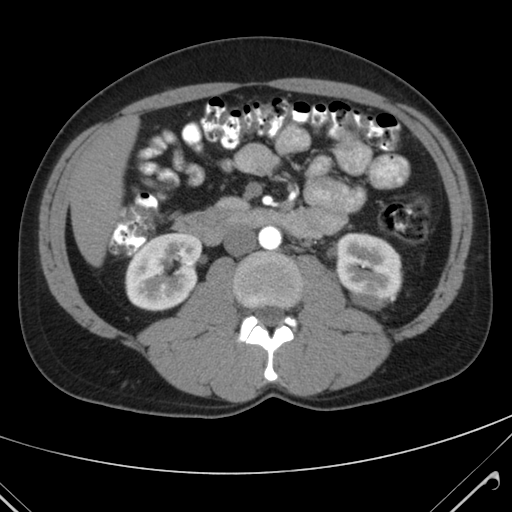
Picture 1: Contrast-enhanced CT (arterial phase), axial slice, soft-tissue window (W 400, L 40), mean of 3 thin slices.
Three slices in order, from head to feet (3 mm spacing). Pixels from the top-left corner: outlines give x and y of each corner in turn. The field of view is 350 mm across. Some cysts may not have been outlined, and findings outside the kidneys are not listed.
| Finding | Details | Position |
|---|---|---|
| Right kidney | 64 mm in long axis | <outline>171 233 187 234 199 238 201 243 201 254 194 267 196 282 184 301 157 311 139 307 131 303 126 293 127 267 129 261 148 240</outline> |
| Left kidney | 55 × 43 mm | <outline>364 234 386 241 398 254 401 263 401 284 393 298 382 301 374 294 351 292 342 284 337 262 338 242 343 236</outline> |
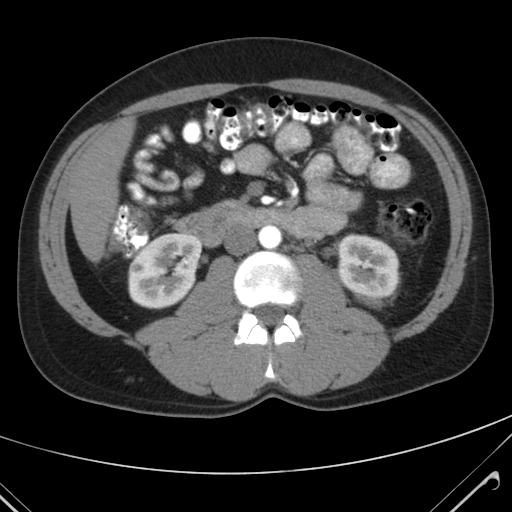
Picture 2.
| Finding | Details | Position |
|---|---|---|
| Right kidney | 62 × 44 mm | <outline>172 233 199 238 201 251 194 282 179 302 152 308 133 301 128 291 129 264 149 241</outline> |
| Left kidney | 51 × 41 mm | <outline>360 235 382 240 395 251 398 261 398 281 392 295 379 298 355 294 343 285 338 268 339 245 343 237</outline> |
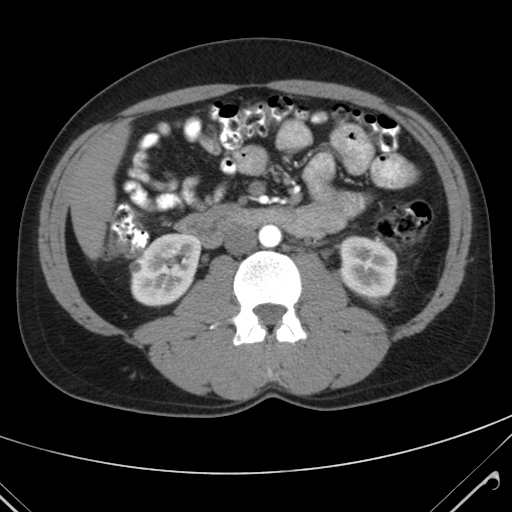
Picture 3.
| Finding | Details | Position |
|---|---|---|
| Right kidney | 60 × 40 mm, mean 115 HU | <outline>168 234 195 236 199 240 201 248 198 266 188 290 177 300 167 304 147 305 136 301 131 288 131 272 140 270 141 264 135 260 151 241</outline> |
| Left kidney | 49 × 39 mm, averaging 110 HU | <outline>354 236 380 241 393 250 396 267 395 283 390 293 379 297 367 297 352 291 344 283 340 269 342 240</outline> |